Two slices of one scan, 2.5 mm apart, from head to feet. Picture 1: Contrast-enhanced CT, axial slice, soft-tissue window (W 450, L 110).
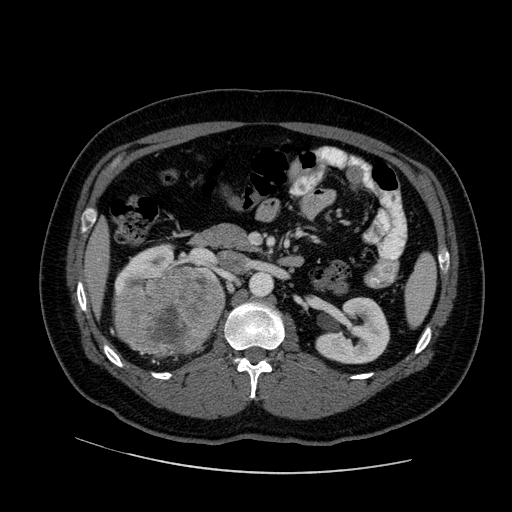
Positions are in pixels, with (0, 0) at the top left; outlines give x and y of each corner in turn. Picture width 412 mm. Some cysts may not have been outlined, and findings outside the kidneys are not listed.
FINDINGS:
1. The right kidney is seen; <outline>160 243 170 243 174 245 175 258 180 253 185 254 193 264 201 267 172 266 157 276 115 294 114 284 117 274 131 256</outline>.
2. The region outlined for the mass in the right kidney is seen; <outline>172 267 206 268 212 271 223 288 225 304 210 336 199 349 158 358 131 349 117 336 113 320 114 295</outline>.
3. The picture shows the left kidney, 6.1 × 5.2 cm; <outline>352 298 369 298 377 303 388 326 389 338 385 349 376 359 364 363 343 363 323 356 316 348 316 341 324 334 340 333 349 338 353 344 356 343 358 338 351 335 350 328 363 320 359 316 349 317 343 311 343 305</outline>.
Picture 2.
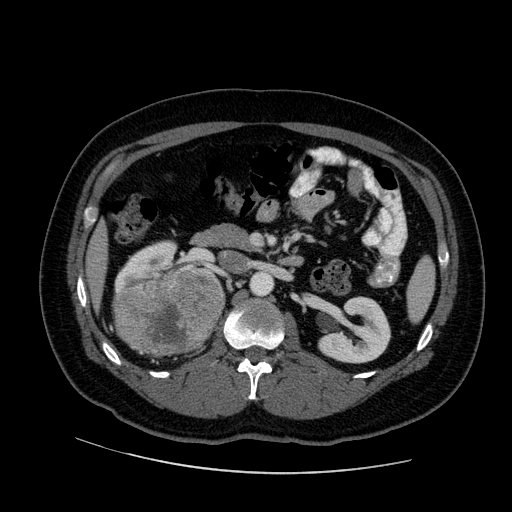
FINDINGS:
1. Right kidney: <outline>159 240 174 241 177 245 175 258 178 257 179 251 183 251 199 267 172 267 151 278 126 287 116 293 114 291 117 273 129 256</outline>.
2. The region outlined for the mass in the right kidney is seen; <outline>191 266 212 271 221 284 225 304 211 336 199 349 158 358 131 349 116 334 112 301 114 294 121 289 173 268</outline>.
3. Left kidney: <outline>359 296 372 299 382 309 389 325 390 337 386 349 376 359 362 363 342 362 324 355 318 346 320 338 331 333 341 333 354 343 359 338 354 334 353 329 354 326 362 324 362 319 358 314 347 314 344 309 345 302 350 298</outline>.
IMPRESSION: Tissue diagnosis of the mass in the right kidney: clear cell renal cell carcinoma.